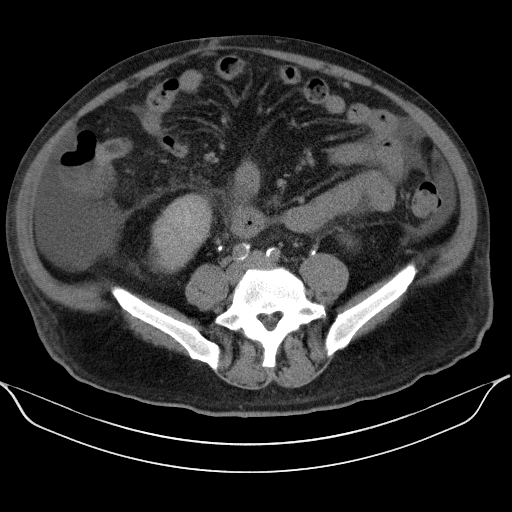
Picture 1: Axial slice of a delayed-phase CT, soft-tissue window (W 360, L 60).
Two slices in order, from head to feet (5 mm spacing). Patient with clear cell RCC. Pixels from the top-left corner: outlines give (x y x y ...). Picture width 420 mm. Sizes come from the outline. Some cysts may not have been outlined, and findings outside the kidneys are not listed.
Right kidney: 7.5 × 4.5 cm, about 65 HU; outline (187 193 196 193 207 198 212 211 210 233 194 258 175 273 165 274 152 271 148 258 150 230 161 209). Left kidney: 2.2 cm in long axis, averaging −10 HU; outline (342 230 349 231 358 239 359 248 357 250 347 250 345 245 339 243 336 236).
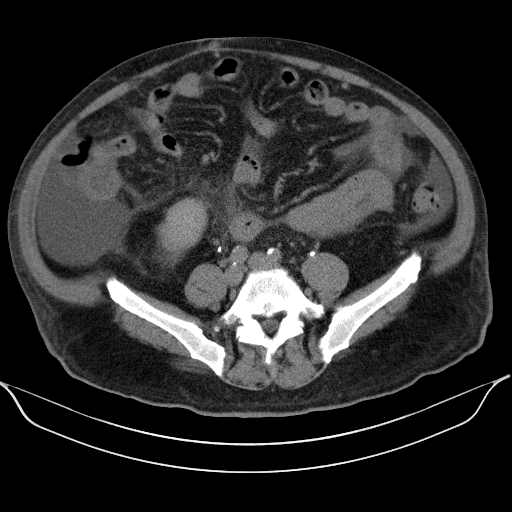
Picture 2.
The picture shows the right kidney, 6.2 × 3.7 cm; outline (187 197 198 198 207 209 207 228 201 239 172 267 167 266 157 257 159 250 155 227 163 219 166 209 176 201).